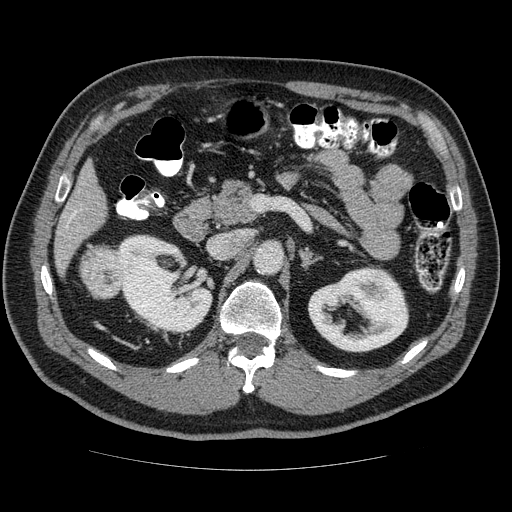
Picture 1: Axial slice of a contrast-enhanced CT (venous phase), soft-tissue window (W 400, L 50).
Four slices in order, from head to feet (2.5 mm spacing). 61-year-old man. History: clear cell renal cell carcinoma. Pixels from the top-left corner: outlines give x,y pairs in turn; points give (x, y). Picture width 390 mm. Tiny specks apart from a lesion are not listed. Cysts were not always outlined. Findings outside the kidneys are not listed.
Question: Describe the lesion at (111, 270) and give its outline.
Answer: Edge of the mass in the right kidney, 4.4 × 3.9 cm; outline (102,244,117,249,129,263,129,272,119,291,112,297,95,298,82,281,79,272,80,262,89,245).
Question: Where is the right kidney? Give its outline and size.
Answer: Outline (138,234,149,235,174,245,185,260,183,267,170,256,163,255,159,259,166,260,163,264,168,270,179,271,181,275,188,277,187,283,196,281,209,289,212,296,207,313,195,328,183,332,163,330,130,308,120,290,130,272,127,259,117,248,125,238), 8.7 × 5.5 cm, mean 160 HU.
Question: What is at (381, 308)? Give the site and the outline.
Answer: Left kidney, 7.8 × 6.5 cm; outline (354,270,384,270,403,291,408,309,406,328,390,343,368,351,347,351,336,347,319,334,309,316,308,303,311,294).
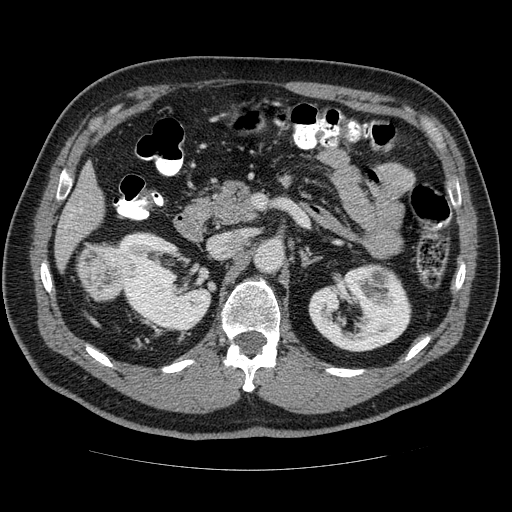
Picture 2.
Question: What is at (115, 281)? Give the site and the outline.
Answer: Edge of the mass in the right kidney, 4.6 × 4.4 cm; outline (104,242,118,245,130,252,133,272,115,297,99,301,82,287,76,266,77,257,86,245).
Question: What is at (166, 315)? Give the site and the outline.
Answer: Right kidney, averaging 160 HU; outline (147,232,176,247,179,258,164,254,159,258,163,265,176,275,175,284,180,287,185,283,189,288,205,288,211,297,205,315,194,327,186,330,163,328,143,317,129,304,122,290,133,276,134,262,130,252,118,244,125,235).
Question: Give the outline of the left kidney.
Answer: Outline (378,265,392,271,405,291,411,310,408,324,400,336,379,347,365,351,342,349,322,336,314,326,308,310,311,296,317,290,335,284,353,269), 7.9 × 6.6 cm, averaging 150 HU.
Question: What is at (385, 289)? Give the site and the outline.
Answer: Edge of the left renal cyst (part 1 of 2), 1.6 × 0.5 cm; outline (367,284,371,287,386,288,387,290,385,291,367,291).
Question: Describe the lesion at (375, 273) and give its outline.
Answer: Edge of the left renal cyst (part 2 of 2), 1.3 × 1.1 cm; outline (374,271,380,271,386,276,384,285,372,283,371,275).
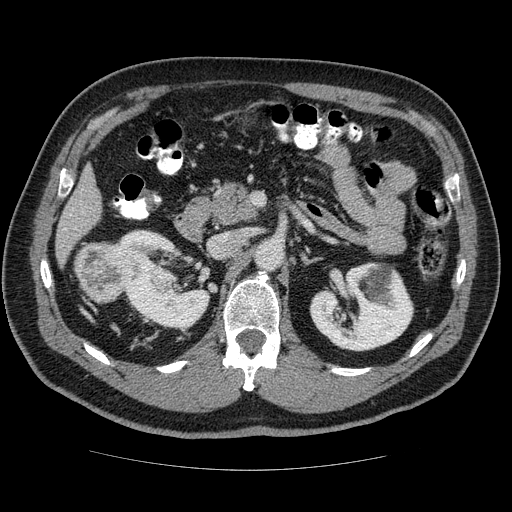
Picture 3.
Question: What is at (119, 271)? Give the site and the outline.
Answer: Edge of the mass in the right kidney, 5.1 × 4.9 cm; outline (119,241,131,246,136,252,138,271,131,287,114,300,98,303,79,285,74,272,75,256,86,243).
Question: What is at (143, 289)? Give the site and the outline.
Answer: Right kidney, about 155 HU; outline (135,229,146,229,161,234,173,243,173,255,162,254,159,251,151,259,155,262,167,261,162,267,175,275,178,285,185,286,184,289,201,288,207,291,209,299,207,306,192,326,177,328,160,325,144,316,131,304,125,291,131,287,138,274,139,259,131,246,119,241,123,235).
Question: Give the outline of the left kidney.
Answer: Outline (372,262,378,263,368,268,359,286,365,296,372,300,388,290,394,269,399,274,413,305,411,320,399,337,372,349,354,351,336,346,316,327,310,313,311,301,315,293,324,289,332,289,352,268), mean 155 HU.
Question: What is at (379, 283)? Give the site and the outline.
Answer: Left renal cyst, 3.0 cm in long axis, about 20 HU; outline (380,263,384,263,391,266,393,269,391,275,391,283,388,286,388,289,384,293,371,299,366,297,362,289,364,286,361,285,361,282,368,268,376,267).
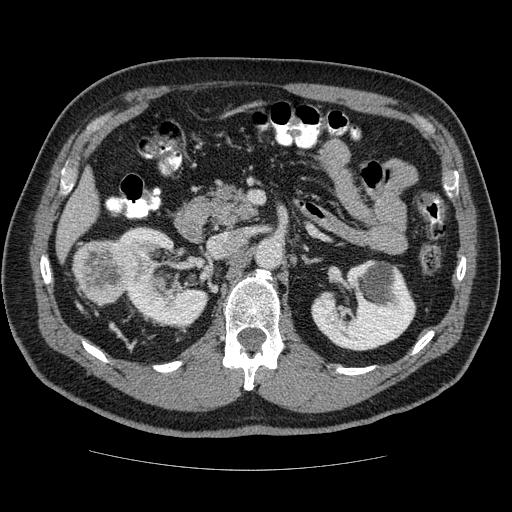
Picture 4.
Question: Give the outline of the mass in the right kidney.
Answer: Outline (119,237,127,243,138,243,148,260,141,283,122,293,115,302,101,306,88,299,78,288,72,271,73,256,78,247,91,240), 5.9 × 5.1 cm, about 105 HU.
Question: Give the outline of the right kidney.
Answer: Outline (139,226,149,227,164,233,172,241,173,247,171,252,160,248,159,254,153,258,158,262,170,260,171,264,161,265,157,272,169,274,181,285,200,289,207,295,203,311,189,325,161,324,145,316,131,302,126,292,141,283,149,260,138,243,127,242,120,238,127,230).
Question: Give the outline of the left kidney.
Answer: Outline (367,261,375,261,367,267,358,284,365,298,374,301,384,297,395,281,393,266,396,267,415,305,412,320,399,337,375,348,358,351,334,344,318,328,312,317,311,307,320,292,334,292,337,304,344,309,349,321,355,311,357,300,353,290,340,284,345,281,349,270), mean 160 HU.
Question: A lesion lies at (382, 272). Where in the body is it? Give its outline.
Answer: Left renal cyst, 3.1 cm in long axis, about 15 HU; outline (382,261,391,264,393,268,394,280,389,291,382,298,374,300,368,299,359,287,360,278,367,267,375,262).